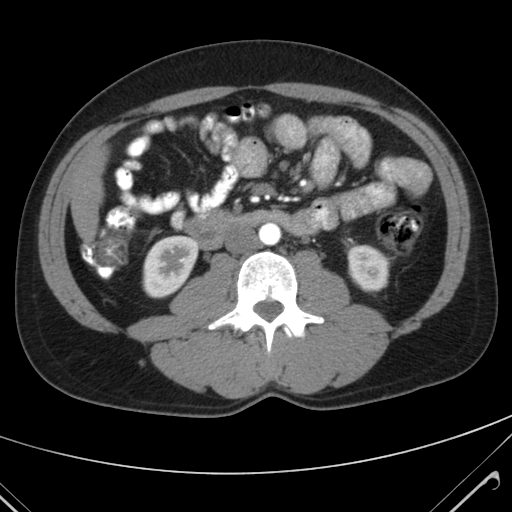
Arterial-phase CT, axial slice, soft-tissue window (W 400, L 40), mean of 3 thin slices.
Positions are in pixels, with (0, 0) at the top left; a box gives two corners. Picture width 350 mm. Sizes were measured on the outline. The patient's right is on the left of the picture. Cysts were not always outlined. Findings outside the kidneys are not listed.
Right kidney: 5.0 × 3.3 cm; box x1=143 y1=236 x2=198 y2=297. Left kidney: 3.5 × 2.7 cm, averaging 130 HU; box x1=348 y1=245 x2=388 y2=291.